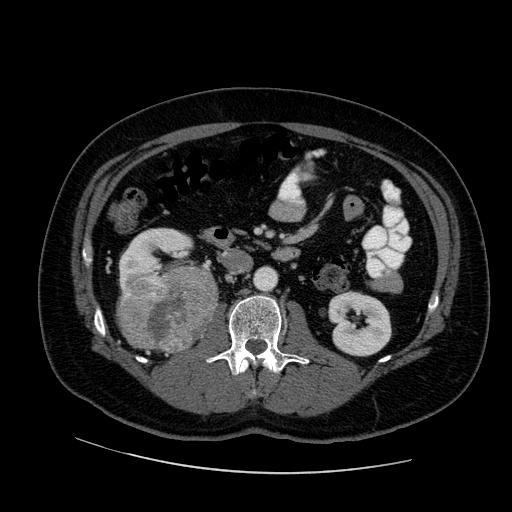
Axial slice of a contrast-enhanced CT, soft-tissue window (W 450, L 110).
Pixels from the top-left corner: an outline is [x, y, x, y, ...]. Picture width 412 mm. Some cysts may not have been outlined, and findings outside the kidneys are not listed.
[{"finding": "right kidney", "outline": "[168, 227, 191, 236, 194, 247, 188, 257, 198, 265, 170, 267, 160, 274, 137, 275, 121, 292, 118, 262, 134, 236, 149, 228]"}, {"finding": "region outlined for the tumor in the right kidney", "outline": "[189, 265, 199, 266, 211, 271, 216, 282, 218, 300, 212, 320, 207, 324, 202, 337, 190, 348, 174, 353, 131, 347, 117, 325, 116, 308, 118, 297, 132, 278, 141, 275, 160, 275, 170, 268]"}, {"finding": "left kidney", "details": "58 × 51 mm", "outline": "[354, 292, 371, 296, 383, 304, 390, 318, 390, 337, 382, 349, 359, 356, 337, 348, 333, 339, 336, 323, 330, 321, 328, 312, 330, 301, 335, 295]"}]
The tumor in the right kidney proved to be clear cell renal cell carcinoma.